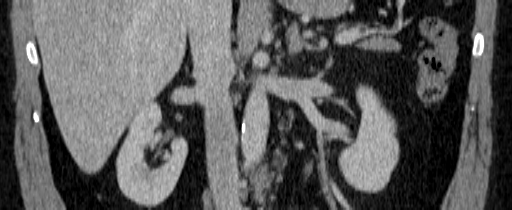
Coronal reformat of a contrast-enhanced CT, soft-tissue window.
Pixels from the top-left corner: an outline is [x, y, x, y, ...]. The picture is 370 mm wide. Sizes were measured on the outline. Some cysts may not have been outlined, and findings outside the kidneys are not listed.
The picture shows the right kidney, outline [149, 102, 156, 102, 161, 111, 161, 121, 155, 130, 155, 142, 149, 144, 144, 150, 147, 165, 155, 169, 161, 165, 169, 151, 172, 139, 179, 135, 186, 141, 187, 154, 181, 173, 167, 198, 156, 206, 142, 206, 128, 198, 120, 189, 116, 161, 133, 119]. The left kidney is seen (78 × 44 mm); outline [359, 86, 372, 89, 393, 119, 399, 147, 398, 159, 388, 181, 376, 192, 355, 189, 345, 178, 339, 164, 342, 150, 355, 140, 362, 111, 356, 95].